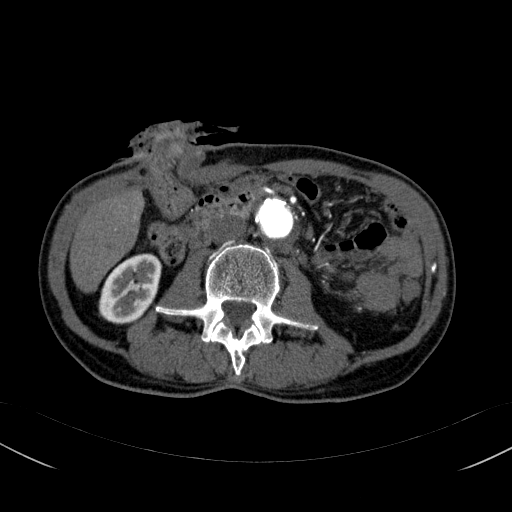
Picture 1: Arterial-phase CT, axial slice, soft-tissue window (W 450, L 110), mean of 3 thin slices.
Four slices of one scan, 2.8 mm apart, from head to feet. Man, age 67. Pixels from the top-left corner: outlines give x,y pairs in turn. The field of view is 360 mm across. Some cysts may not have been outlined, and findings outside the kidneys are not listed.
[{"finding": "right kidney", "details": "58 × 37 mm", "outline": "(134,255,157,256,161,265,158,289,143,316,126,323,114,323,103,319,99,314,98,303,108,274,120,262)"}]
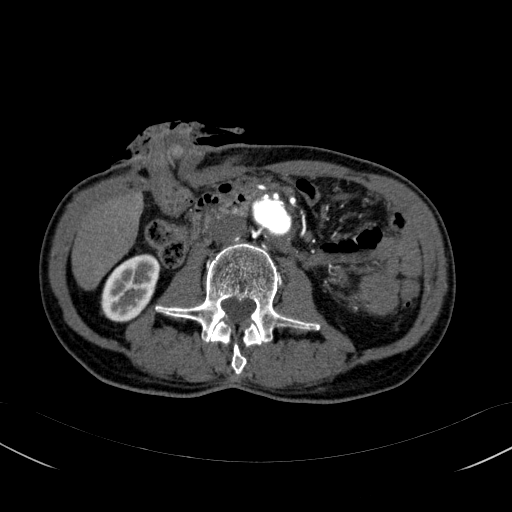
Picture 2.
[{"finding": "right kidney", "details": "55 × 34 mm", "outline": "(147,254,156,257,160,269,157,283,141,314,126,321,113,321,103,315,101,294,112,270,136,255)"}]
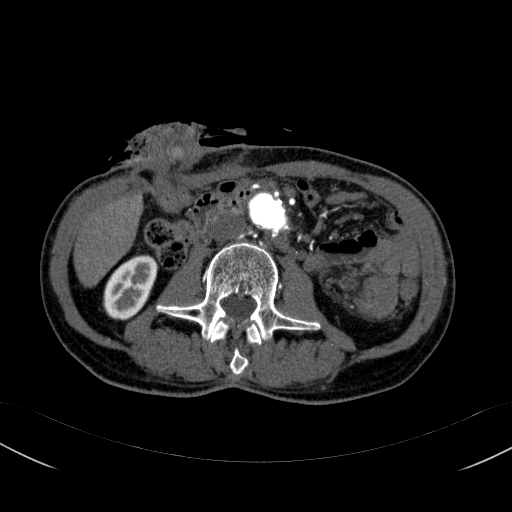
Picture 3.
[{"finding": "right kidney", "details": "52 × 32 mm", "outline": "(151,256,157,264,157,272,143,307,127,319,108,316,103,306,103,293,112,272,133,257)"}]
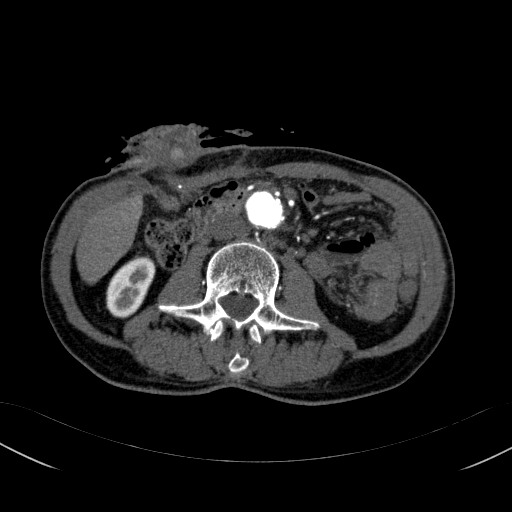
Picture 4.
[{"finding": "right kidney", "details": "48 × 28 mm", "outline": "(141,257,151,259,154,263,155,272,142,303,133,314,126,317,114,316,107,307,106,299,111,278,130,260)"}]